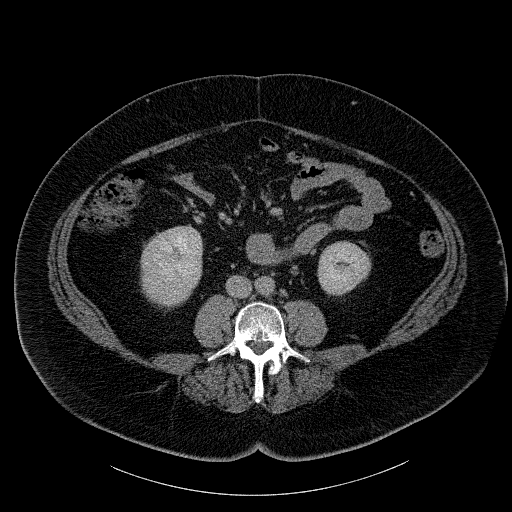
Picture 1: Axial slice of a contrast-enhanced CT (delayed phase), soft-tissue window (W 360, L 60).
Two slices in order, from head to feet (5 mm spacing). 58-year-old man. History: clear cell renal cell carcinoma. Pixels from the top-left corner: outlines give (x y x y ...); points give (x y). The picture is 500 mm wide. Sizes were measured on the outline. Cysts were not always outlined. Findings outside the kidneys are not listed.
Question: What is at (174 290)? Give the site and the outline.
Answer: Right kidney, 86 mm in long axis, about 95 HU; outline (190 225 199 232 203 244 200 279 190 296 179 306 170 308 158 306 141 292 142 250 155 234 172 227).
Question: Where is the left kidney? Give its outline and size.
Answer: Outline (346 240 369 255 371 268 368 277 341 296 329 295 320 287 317 275 320 254 328 245), 57 mm in long axis, averaging 95 HU.
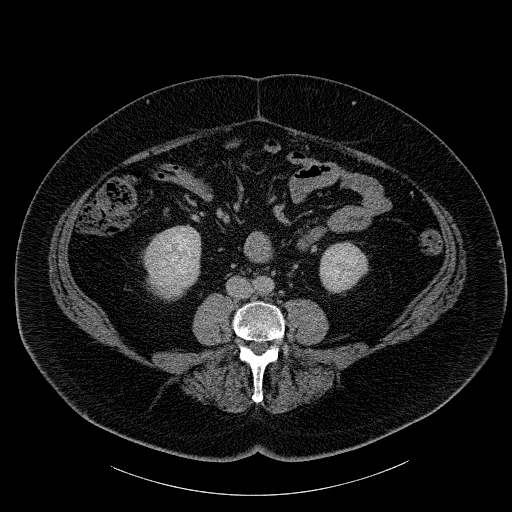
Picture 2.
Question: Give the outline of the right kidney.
Answer: Outline (178 225 189 225 200 235 200 273 183 296 168 301 148 289 143 252 154 234), 78 mm in long axis, averaging 95 HU.
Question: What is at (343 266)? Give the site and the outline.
Answer: Left kidney, 54 × 48 mm, mean 95 HU; outline (349 241 365 255 368 270 352 288 342 292 330 292 320 280 320 259 330 245).